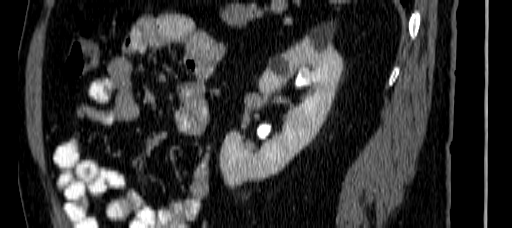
Sagittal reformat of a delayed-phase CT, soft-tissue window (W 450, L 110).
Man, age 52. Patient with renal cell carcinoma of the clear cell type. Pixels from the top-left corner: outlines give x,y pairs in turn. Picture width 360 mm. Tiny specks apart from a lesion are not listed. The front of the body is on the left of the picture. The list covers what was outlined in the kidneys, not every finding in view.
| Finding | Details | Position |
|---|---|---|
| Left renal cyst (no. 1) | 18 × 14 mm, mean 10 HU | outline (276,54,281,54,289,64,289,73,286,77,281,77,273,73,268,66,271,57) |
| Left kidney | – | outline (305,36,312,49,317,53,323,52,332,44,342,58,343,70,330,112,313,141,271,177,264,177,259,181,244,181,234,188,229,187,224,181,219,158,225,135,229,132,240,132,259,145,261,140,256,133,257,125,266,121,272,126,273,130,279,130,283,124,283,115,288,109,285,102,269,102,258,111,259,117,255,119,256,111,251,108,251,100,258,91,257,83,262,72,268,68,281,78,287,77,290,65,282,54) |
| Left renal cyst (no. 2) | 25 × 18 mm, about 5 HU | outline (329,21,335,22,335,26,330,45,322,52,316,52,312,49,307,38,310,29,316,28,323,22,325,23) |